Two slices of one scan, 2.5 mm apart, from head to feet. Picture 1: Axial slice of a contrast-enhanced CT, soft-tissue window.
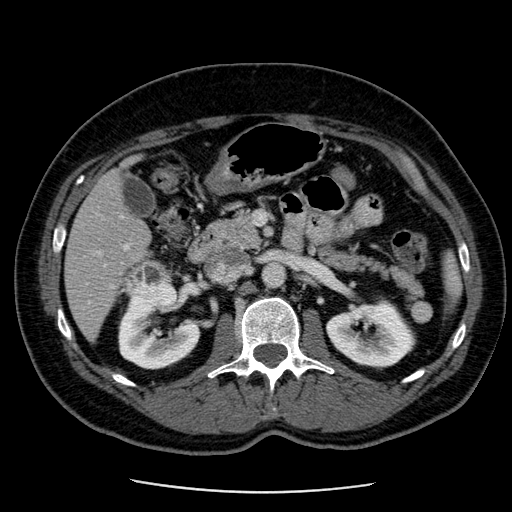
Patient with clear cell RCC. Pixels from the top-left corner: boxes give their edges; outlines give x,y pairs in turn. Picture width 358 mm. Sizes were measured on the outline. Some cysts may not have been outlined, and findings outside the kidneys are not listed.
Edge of the tumor in the right kidney: 34 × 23 mm; outline (147,260,157,261,164,265,170,275,170,280,158,287,154,293,148,295,133,295,125,291,123,284,124,276,134,266). The picture shows the right kidney (part 1 of 2), 64 × 56 mm; outline (171,281,187,299,178,310,160,314,162,336,166,336,168,328,192,317,200,327,200,337,190,354,174,364,156,369,137,366,120,355,118,344,119,324,127,309,129,295,151,295). The picture shows the right kidney (part 2 of 2), 5 × 3 mm; box (left=171, top=317, right=176, bottom=323). The left kidney is seen (64 × 48 mm); outline (386,300,396,307,411,328,415,339,411,351,395,364,383,367,358,364,338,351,327,334,327,322,332,316,354,306).
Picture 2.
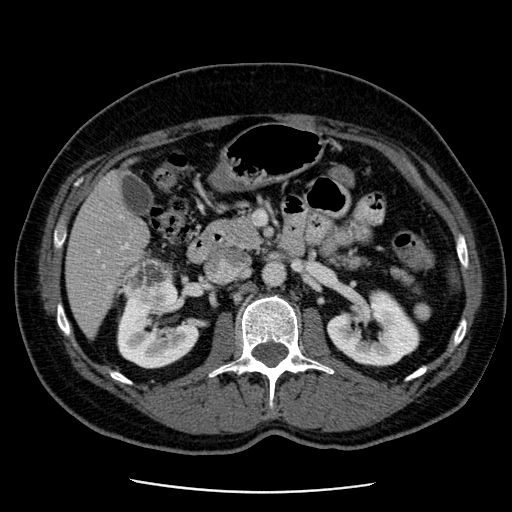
A tumor in the right kidney is seen (38 × 27 mm); outline (145,258,158,258,171,267,172,280,156,296,143,300,130,297,123,292,122,278,125,271). The picture shows the right kidney, 66 × 56 mm; outline (173,280,178,292,185,296,185,300,176,312,178,315,177,321,168,324,175,326,187,317,192,317,198,330,197,339,190,352,175,362,157,368,140,367,124,358,118,349,117,332,125,305,124,294,147,301,160,294,165,285). Left kidney: 66 × 53 mm; outline (375,291,386,292,395,298,415,325,419,338,414,351,396,363,384,366,356,362,337,349,327,330,332,317,342,312,350,312,352,306,361,302,368,301,369,295).